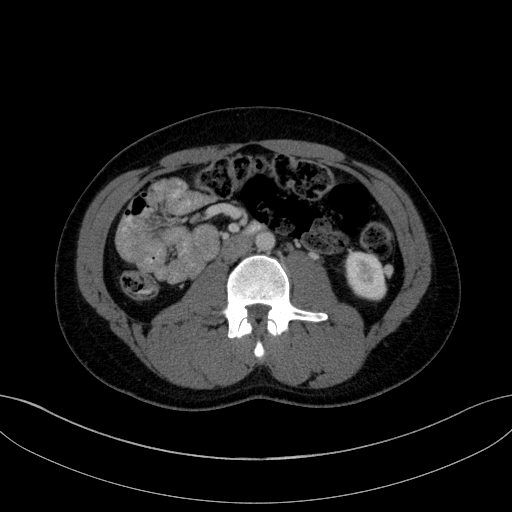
Picture 1: Venous-phase CT, axial slice, soft-tissue window, mean of 3 thin slices.
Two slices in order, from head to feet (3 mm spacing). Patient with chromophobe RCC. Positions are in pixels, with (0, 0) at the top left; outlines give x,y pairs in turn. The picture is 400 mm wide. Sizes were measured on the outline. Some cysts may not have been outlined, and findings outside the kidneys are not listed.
- Left kidney: 45 mm in long axis; outline (349,252,366,252,374,254,378,258,383,268,387,287,383,299,378,300,364,299,357,297,352,293,347,282,344,267)
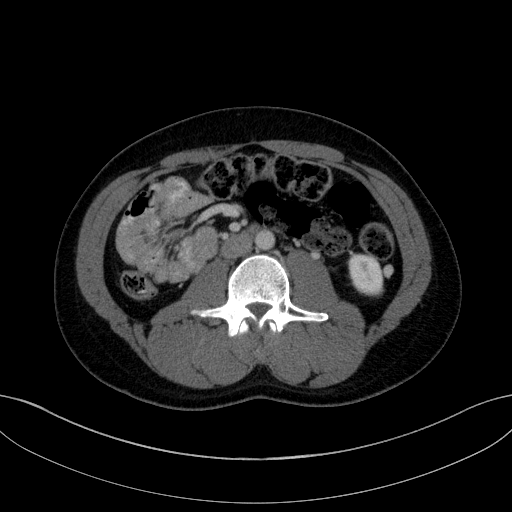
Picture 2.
- Left kidney: 40 mm in long axis; outline (354,253,373,255,378,260,383,277,383,292,381,295,376,297,366,296,359,294,353,287,349,278,348,261,350,254)